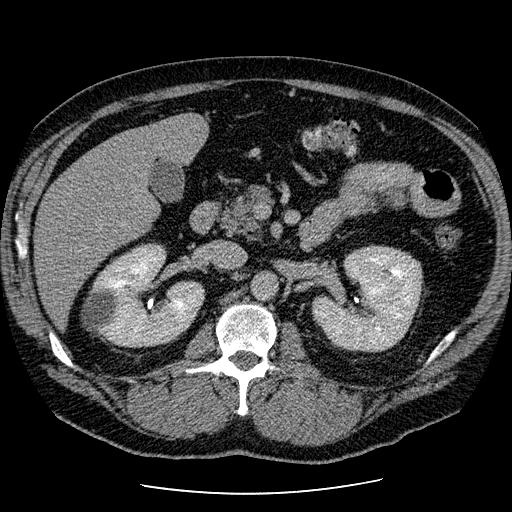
Picture 1: Contrast-enhanced CT (delayed phase), axial slice, soft-tissue window.
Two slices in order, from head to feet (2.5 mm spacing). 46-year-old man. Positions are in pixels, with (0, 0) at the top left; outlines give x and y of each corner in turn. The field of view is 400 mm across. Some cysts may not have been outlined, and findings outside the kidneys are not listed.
[{"finding": "cyst in the middle part of the right kidney", "details": "39 mm in long axis", "outline": "<outline>107 288 115 291 118 301 115 310 116 317 114 322 100 328 98 334 94 335 85 330 81 320 83 304 89 293</outline>"}, {"finding": "right kidney", "details": "91 × 80 mm", "outline": "<outline>141 244 160 244 166 253 161 270 171 263 176 263 180 270 161 281 153 290 152 293 155 294 155 302 164 298 167 289 176 282 193 280 200 282 204 288 203 303 189 326 171 342 147 347 124 347 111 344 98 334 100 328 114 321 118 297 115 290 108 287 89 292 98 273 117 256</outline>"}, {"finding": "left kidney", "details": "95 × 80 mm", "outline": "<outline>372 245 385 246 408 252 419 260 422 276 419 303 406 333 392 347 379 351 350 350 337 347 331 344 321 326 313 319 312 301 322 294 332 298 327 285 335 275 339 276 349 301 355 307 360 307 360 304 353 300 353 296 358 296 357 291 359 285 351 283 343 266 350 252</outline>"}]
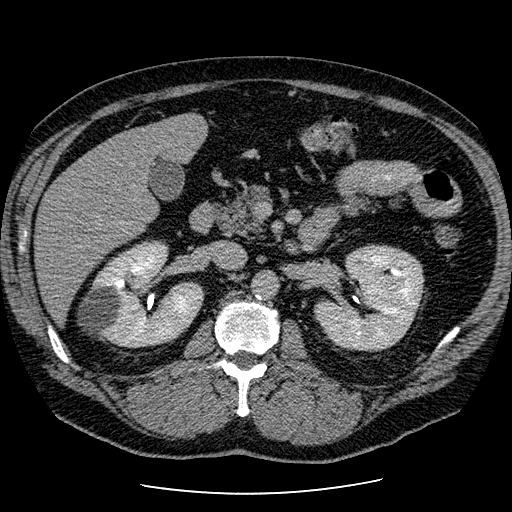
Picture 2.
[{"finding": "cyst in the middle part of the right kidney", "details": "44 mm in long axis", "outline": "<outline>112 285 116 288 121 300 119 315 115 323 103 330 100 336 89 335 78 324 79 306 89 290 100 286</outline>"}, {"finding": "right kidney", "outline": "<outline>143 241 161 241 168 248 165 265 176 261 182 271 163 277 151 289 156 294 153 310 169 288 181 281 193 281 202 286 204 293 202 304 192 323 170 342 143 347 113 344 100 336 103 330 115 323 122 305 121 296 112 285 91 289 92 282 109 259</outline>"}, {"finding": "left kidney", "details": "94 × 80 mm", "outline": "<outline>372 244 393 247 415 256 422 269 422 292 414 318 403 337 390 347 371 351 334 345 314 318 313 310 315 303 322 298 334 300 327 287 334 276 344 271 347 254</outline>"}]